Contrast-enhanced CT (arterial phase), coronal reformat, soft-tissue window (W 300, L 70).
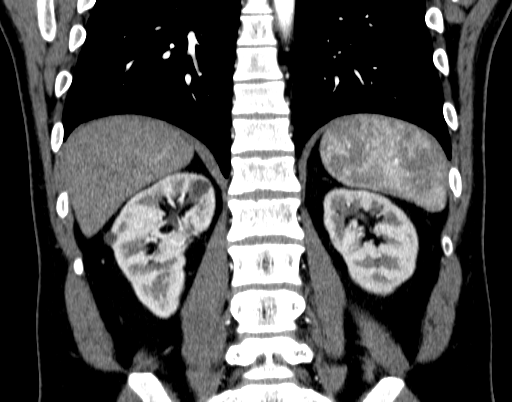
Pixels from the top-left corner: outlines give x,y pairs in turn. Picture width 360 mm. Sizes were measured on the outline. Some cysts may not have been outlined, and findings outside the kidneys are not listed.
The picture shows the right kidney, outline (174,173,198,173,208,179,213,189,214,208,211,221,207,229,193,237,185,250,186,261,183,268,185,283,177,309,169,317,158,317,150,313,138,300,129,280,118,266,111,246,116,242,118,234,110,230,120,210,128,199,141,190). Left kidney: 84 × 55 mm; outline (330,190,366,190,382,195,394,203,413,224,417,237,415,266,411,276,391,292,384,294,370,292,352,279,345,261,333,245,325,228,323,203).